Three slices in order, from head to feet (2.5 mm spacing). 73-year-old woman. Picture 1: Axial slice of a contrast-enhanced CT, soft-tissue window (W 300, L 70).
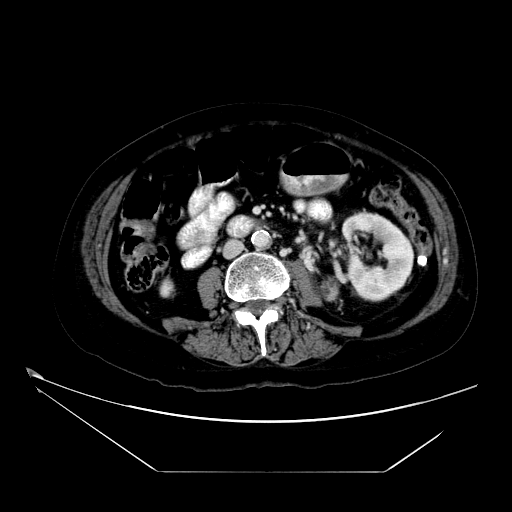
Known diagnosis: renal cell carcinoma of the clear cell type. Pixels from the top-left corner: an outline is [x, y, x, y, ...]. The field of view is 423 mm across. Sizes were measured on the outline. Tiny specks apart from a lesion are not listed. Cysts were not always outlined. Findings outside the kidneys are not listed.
The right kidney is seen (16 mm in long axis, averaging 115 HU); outline [165, 279, 170, 279, 173, 283, 174, 289, 171, 297, 163, 297, 159, 292, 160, 285, 162, 280]. Outer part of the region outlined for the mass in the left kidney: outline [327, 282, 333, 282, 335, 288, 329, 294, 320, 294, 320, 288]. The picture shows the left kidney, 76 × 59 mm; outline [359, 212, 377, 213, 393, 223, 406, 236, 413, 250, 413, 263, 405, 284, 384, 300, 361, 298, 346, 275, 347, 266, 342, 253, 342, 224, 347, 217].
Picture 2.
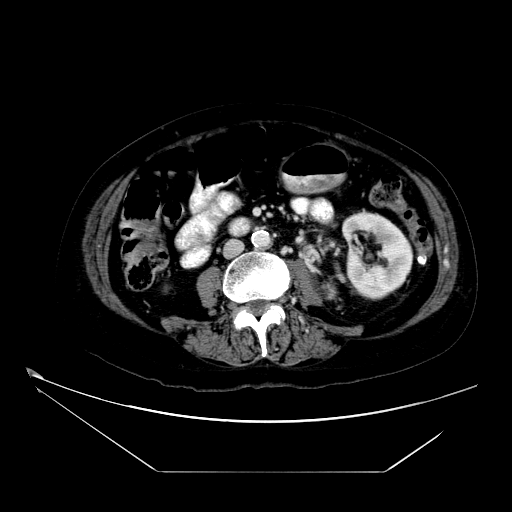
Left kidney: 75 × 57 mm; outline [357, 212, 378, 213, 393, 222, 404, 234, 412, 252, 411, 266, 406, 280, 397, 290, 378, 299, 362, 296, 347, 275, 348, 249, 341, 230, 342, 224, 346, 218].
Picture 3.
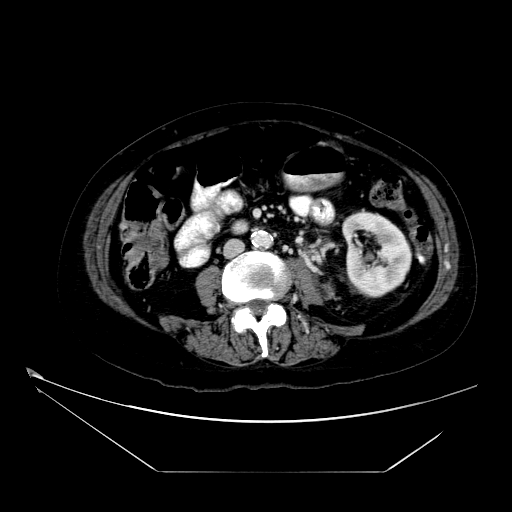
Left kidney: 73 × 56 mm; outline [356, 212, 377, 213, 388, 219, 403, 232, 411, 251, 410, 266, 404, 281, 394, 290, 379, 297, 370, 297, 360, 293, 352, 285, 347, 274, 347, 243, 342, 233, 342, 224, 346, 217].